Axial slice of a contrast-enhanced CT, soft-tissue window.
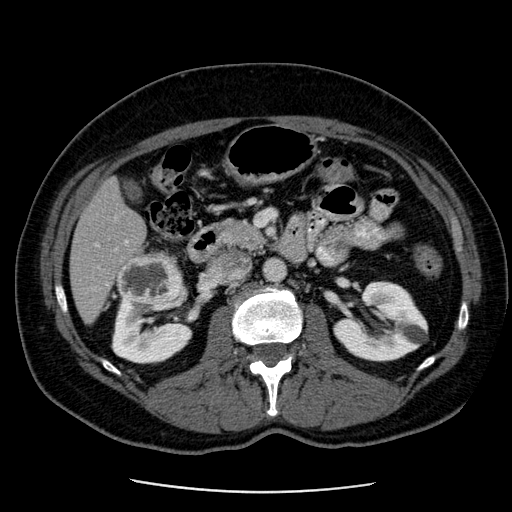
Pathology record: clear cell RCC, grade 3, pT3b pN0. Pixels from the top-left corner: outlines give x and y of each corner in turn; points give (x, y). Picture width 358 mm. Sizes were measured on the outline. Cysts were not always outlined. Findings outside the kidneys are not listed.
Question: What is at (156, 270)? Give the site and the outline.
Answer: Mass in the right kidney, 4.7 × 4.1 cm; <outline>161 251 176 257 181 284 178 293 166 304 157 307 138 304 124 299 118 293 116 285 118 271 131 257</outline>.
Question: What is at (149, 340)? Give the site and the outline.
Answer: Right kidney, 7.1 × 5.7 cm; <outline>182 279 187 292 184 304 187 309 187 323 192 333 188 344 158 363 135 363 115 355 112 349 112 338 120 296 134 304 162 307 178 294</outline>.
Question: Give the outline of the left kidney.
Answer: <outline>371 282 397 284 411 296 428 328 427 331 414 323 403 326 401 334 405 339 419 345 416 350 394 359 372 360 353 355 336 337 335 324 350 313 371 331 388 326 361 301 366 286</outline>.
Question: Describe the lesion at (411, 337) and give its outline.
Answer: Cyst in the middle part of the left kidney, 2.0 × 1.3 cm; <outline>409 324 418 325 427 332 428 339 421 344 413 343 405 338 402 334 402 329 404 326</outline>.